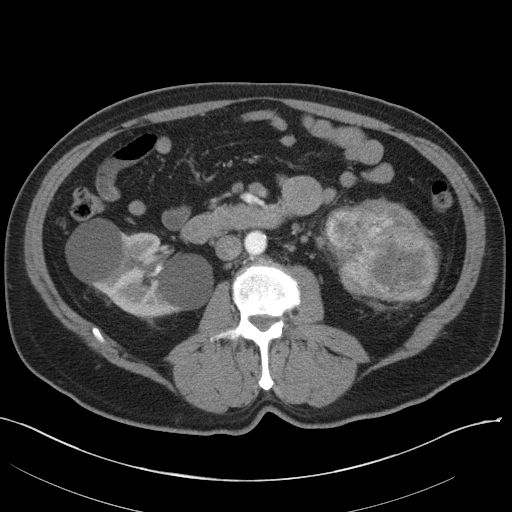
Picture 1: Contrast-enhanced CT, axial slice, soft-tissue window (W 400, L 40).
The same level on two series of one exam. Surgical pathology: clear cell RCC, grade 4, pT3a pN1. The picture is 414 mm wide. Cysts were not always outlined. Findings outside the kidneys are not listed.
- Right renal cyst (no. 1): 5.4 × 4.9 cm, mean 0 HU
- Right kidney: averaging 70 HU
- Right renal cyst (no. 2): 4.9 cm in long axis, mean 0 HU
- Left renal mass: 10.4 × 8.2 cm, averaging 55 HU
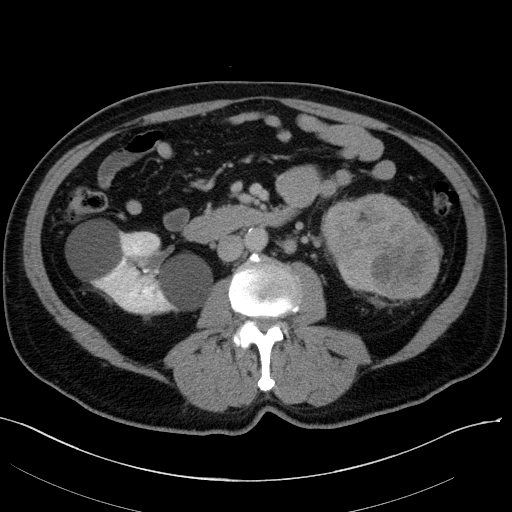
Picture 2: Axial slice of a delayed-phase CT, soft-tissue window (W 350, L 50).
- Right renal cyst (no. 1): 5.3 × 4.7 cm, about 0 HU
- Right kidney
- Right renal cyst (no. 2): 4.7 cm in long axis, about 0 HU
- Left renal mass: 10.5 × 8.0 cm, mean 55 HU
The left renal mass measures 55 HU on picture 1 and 55 HU on picture 2 (delayed phase).